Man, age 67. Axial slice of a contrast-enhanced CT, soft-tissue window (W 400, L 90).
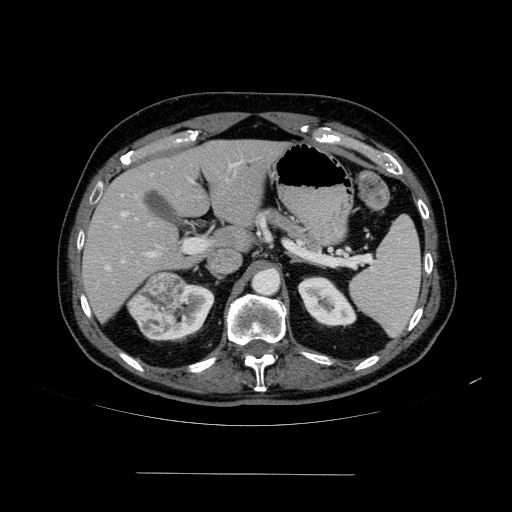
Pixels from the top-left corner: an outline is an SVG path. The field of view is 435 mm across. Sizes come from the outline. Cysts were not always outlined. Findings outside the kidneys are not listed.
- Tumor in the right kidney: 5.7 × 4.2 cm, averaging 130 HU; outline M168 272L180 276L184 280V290L173 323L161 332L147 333L140 329L128 311L126 301L152 275Z
- Right kidney: outline M185 282L211 291L214 296L213 304L201 327L192 334L173 340H153L140 332L161 333L173 323Z
- Left kidney: 5.8 × 3.3 cm; outline M310 277L327 278L348 301L355 313V320L346 325H328L315 320L305 307L298 291V284Z
Pathology of the tumor in the right kidney: clear cell RCC.